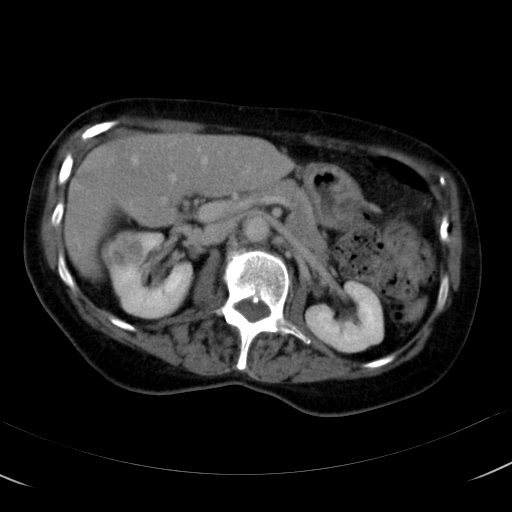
Picture 1: Axial slice of a contrast-enhanced CT (venous phase), soft-tissue window.
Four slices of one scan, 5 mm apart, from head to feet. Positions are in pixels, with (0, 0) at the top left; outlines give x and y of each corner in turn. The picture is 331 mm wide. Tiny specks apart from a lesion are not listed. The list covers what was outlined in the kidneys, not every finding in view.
FINDINGS:
1. The picture shows a right renal mass, 32 × 28 mm; <outline>128 230 135 231 142 235 146 252 140 266 135 268 110 269 105 266 101 257 101 247 103 241 111 234 119 231</outline>.
2. The right kidney is seen (58 × 54 mm); <outline>139 231 161 232 174 241 175 247 185 253 193 267 193 281 179 308 156 319 132 316 123 311 112 289 107 268 123 270 140 266 147 248</outline>.
3. The picture shows the left kidney, 54 × 47 mm; <outline>349 281 366 285 375 293 381 303 384 326 382 341 353 353 340 352 320 340 307 326 305 312 310 306 318 303 333 305 334 299 329 291</outline>.
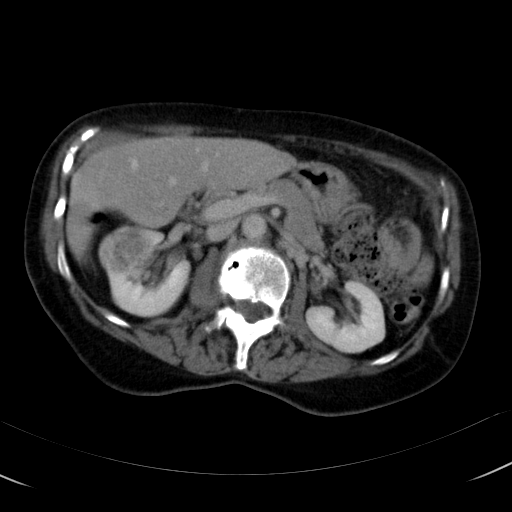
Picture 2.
FINDINGS:
1. The picture shows a right renal mass, 39 × 34 mm; <outline>122 225 144 228 149 231 154 242 150 262 138 275 124 276 108 273 101 265 97 253 104 235</outline>.
2. Right kidney: <outline>146 228 164 234 189 264 188 282 178 301 167 312 152 317 139 317 118 308 112 301 105 272 124 277 142 272 153 258 155 246 152 234</outline>.
3. Left kidney: 54 × 47 mm; <outline>346 281 360 282 375 292 383 307 385 333 383 340 359 353 340 352 319 339 307 325 305 316 309 307 328 304 328 299 341 303 339 289</outline>.
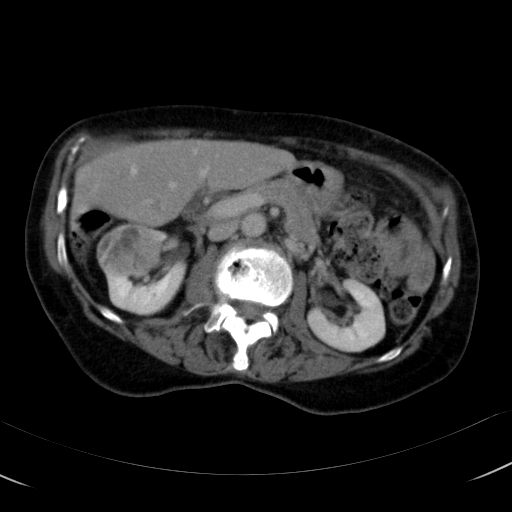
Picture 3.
FINDINGS:
1. A right renal mass is seen (43 mm in long axis); <outline>119 224 142 225 157 234 159 241 157 267 137 277 117 277 103 273 97 261 96 247 103 233</outline>.
2. Right kidney: <outline>152 228 167 233 186 268 178 291 165 309 141 316 119 309 110 303 104 274 117 278 137 278 157 267 160 262 160 240</outline>.
3. The picture shows the left kidney, 52 × 47 mm; <outline>346 278 367 285 376 292 383 307 385 331 383 338 375 345 359 352 343 352 327 345 313 334 307 320 307 313 322 297 330 295 341 301 335 289</outline>.
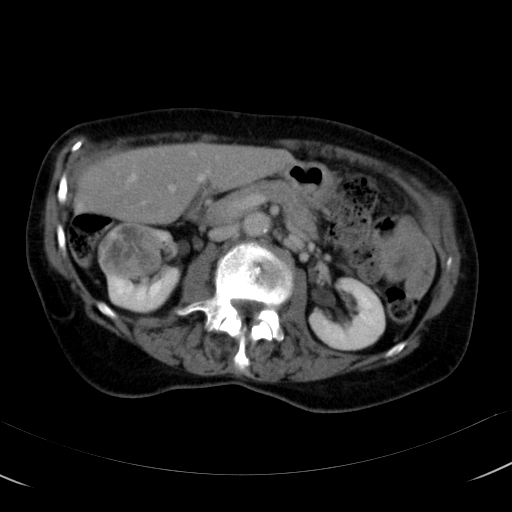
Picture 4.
FINDINGS:
1. The picture shows a right renal mass, 43 mm in long axis; <outline>118 224 144 225 152 228 160 239 161 263 156 272 142 279 117 279 103 273 97 259 97 246 104 234</outline>.
2. The picture shows the right kidney, <outline>151 227 169 232 176 248 176 256 169 263 176 264 180 268 180 276 178 283 165 303 158 309 146 313 133 312 112 304 108 295 105 275 123 281 137 281 156 272 162 262 162 242 156 232</outline>.
3. The left kidney is seen (50 × 47 mm); <outline>341 277 352 277 368 285 383 306 385 326 381 337 361 349 344 350 328 346 314 334 310 325 311 312 328 292 334 298 334 305 326 308 333 317 338 311 347 314 347 307 334 286</outline>.
IMPRESSION: Pathology of the right renal mass: clear cell renal cell carcinoma.